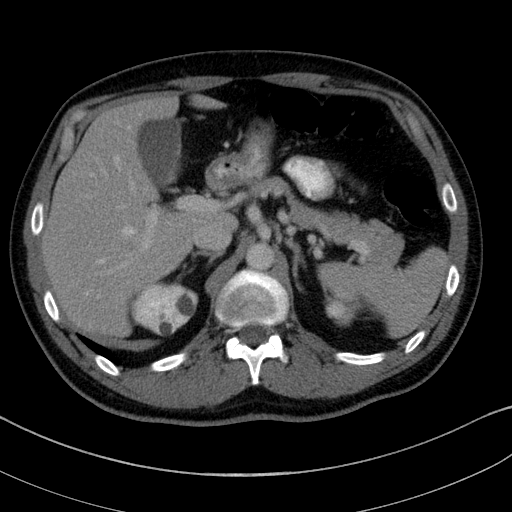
Picture 1: Axial slice of a contrast-enhanced CT (venous phase), soft-tissue window (W 450, L 110), mean of 3 thin slices.
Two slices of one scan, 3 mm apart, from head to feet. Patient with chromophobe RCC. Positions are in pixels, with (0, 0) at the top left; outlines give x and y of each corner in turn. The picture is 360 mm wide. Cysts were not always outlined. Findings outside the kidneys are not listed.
- Right kidney: 4.8 cm in long axis; <outline>159 284 175 284 195 293 195 307 186 292 177 299 174 305 179 314 191 316 173 333 173 325 169 321 159 323 161 335 135 322 132 314 133 303 147 287</outline>
- Left kidney: 2.3 cm in long axis; <outline>327 298 337 299 354 305 355 308 353 317 347 323 340 323 327 316 326 312</outline>
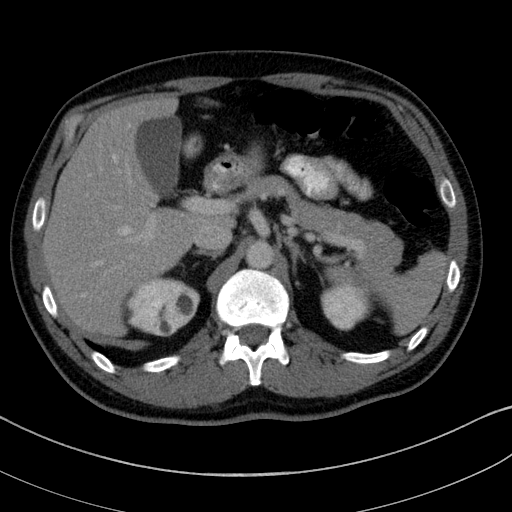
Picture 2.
- Right kidney: 5.3 × 4.2 cm; <outline>158 278 179 280 194 289 198 295 194 316 175 333 166 336 145 332 133 326 128 320 132 311 127 302 131 294 144 283</outline>
- Left kidney: 3.5 × 3.1 cm; <outline>349 285 363 290 369 306 364 318 357 321 350 329 343 330 334 326 325 316 321 296 327 289</outline>